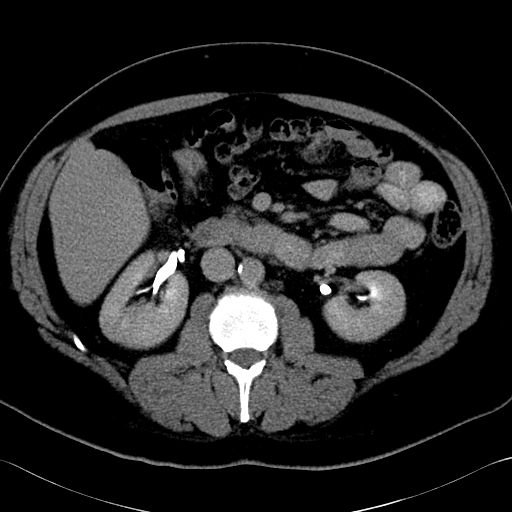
Picture 1: Delayed-phase CT, axial slice, soft-tissue window.
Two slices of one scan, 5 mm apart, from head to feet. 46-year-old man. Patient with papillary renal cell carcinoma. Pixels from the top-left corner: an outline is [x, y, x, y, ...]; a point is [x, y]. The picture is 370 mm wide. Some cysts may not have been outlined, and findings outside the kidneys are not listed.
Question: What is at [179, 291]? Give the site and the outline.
Answer: Right kidney, 7.4 cm in long axis; outline [147, 250, 153, 250, 186, 278, 188, 300, 180, 326, 157, 346, 147, 349, 121, 346, 110, 340, 102, 331, 99, 321, 102, 304, 116, 278, 132, 260].
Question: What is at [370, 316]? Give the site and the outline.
Answer: Left kidney, 6.2 × 5.0 cm; outline [362, 271, 387, 272, 398, 279, 403, 287, 406, 299, 403, 319, 379, 338, 364, 343, 338, 336, 330, 328, 322, 313, 326, 299, 337, 293, 342, 282, 352, 280].
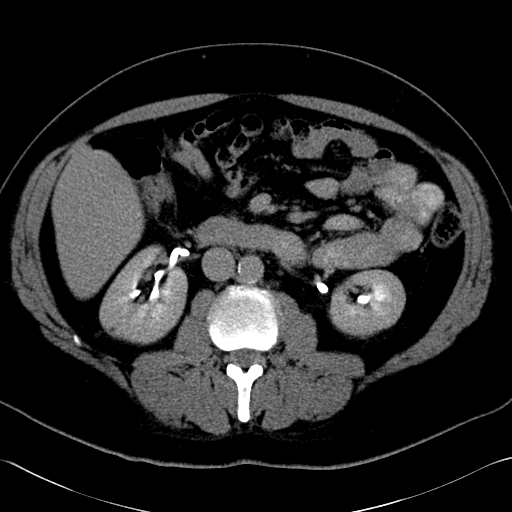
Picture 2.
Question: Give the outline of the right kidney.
Answer: Outline [150, 245, 159, 245, 187, 277, 186, 302, 181, 316, 166, 335, 153, 343, 142, 345, 114, 337, 104, 329, 99, 318, 100, 306, 108, 287, 136, 252], 7.5 cm in long axis.
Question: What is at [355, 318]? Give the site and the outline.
Answer: Left kidney, 5.9 × 4.6 cm; outline [378, 269, 390, 272, 400, 280, 405, 292, 405, 303, 400, 318, 389, 327, 360, 337, 338, 330, 331, 323, 328, 312, 331, 294, 334, 287, 348, 276, 360, 271].